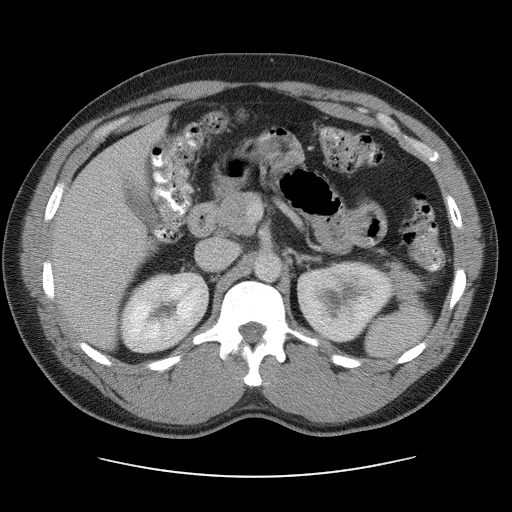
Axial slice of a contrast-enhanced CT, soft-tissue window.
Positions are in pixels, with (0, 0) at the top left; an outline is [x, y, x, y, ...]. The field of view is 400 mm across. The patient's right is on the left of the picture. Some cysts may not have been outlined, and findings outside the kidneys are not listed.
The picture shows the right kidney, 77 × 54 mm; outline [182, 270, 195, 272, 203, 276, 208, 294, 204, 313, 199, 322, 178, 343, 152, 351, 133, 346, 125, 336, 121, 317, 126, 302, 136, 286, 151, 276, 160, 273, 175, 274]. Left kidney: 74 mm in long axis; outline [349, 260, 372, 264, 386, 273, 390, 280, 391, 288, 387, 299, 354, 338, 345, 341, 327, 338, 307, 322, 301, 311, 297, 289, 298, 277, 307, 270].